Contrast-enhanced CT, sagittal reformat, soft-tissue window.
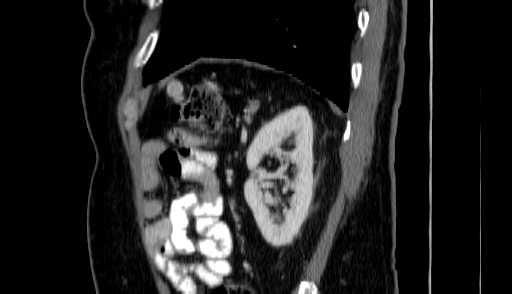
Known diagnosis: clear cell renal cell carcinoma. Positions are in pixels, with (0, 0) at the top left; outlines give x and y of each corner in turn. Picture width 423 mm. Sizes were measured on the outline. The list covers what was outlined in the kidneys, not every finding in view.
FINDINGS: The picture shows the left kidney, 12.1 cm in long axis; <outline>300 103 307 107 313 127 312 199 307 217 290 244 276 247 261 236 244 196 244 185 250 174 246 155 261 125 278 112</outline>.